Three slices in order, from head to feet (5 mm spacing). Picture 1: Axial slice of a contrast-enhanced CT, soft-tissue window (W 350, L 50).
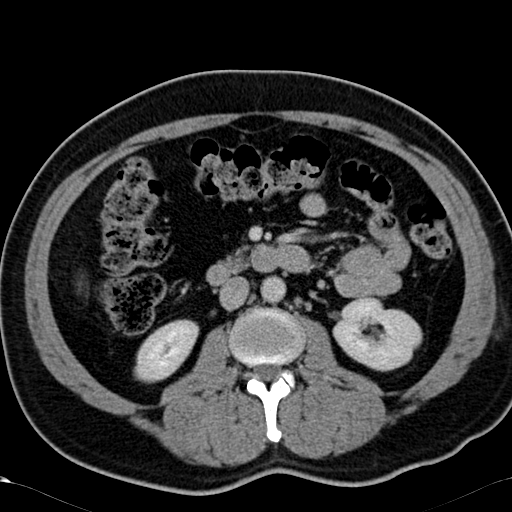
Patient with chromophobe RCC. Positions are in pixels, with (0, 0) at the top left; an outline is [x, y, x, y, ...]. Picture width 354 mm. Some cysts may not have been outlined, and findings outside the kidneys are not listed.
| Finding | Details | Position |
|---|---|---|
| Right kidney | 56 × 31 mm, averaging 130 HU | outline [181, 319, 193, 321, 199, 330, 190, 353, 173, 373, 153, 382, 144, 382, 134, 376, 133, 370, 137, 352, 145, 338, 155, 330, 171, 321] |
| Left kidney | 62 mm in long axis, about 120 HU | outline [361, 297, 373, 297, 380, 299, 386, 308, 407, 312, 418, 322, 422, 334, 421, 342, 414, 349, 411, 359, 404, 365, 382, 371, 363, 365, 346, 354, 335, 340, 333, 329, 347, 303] |
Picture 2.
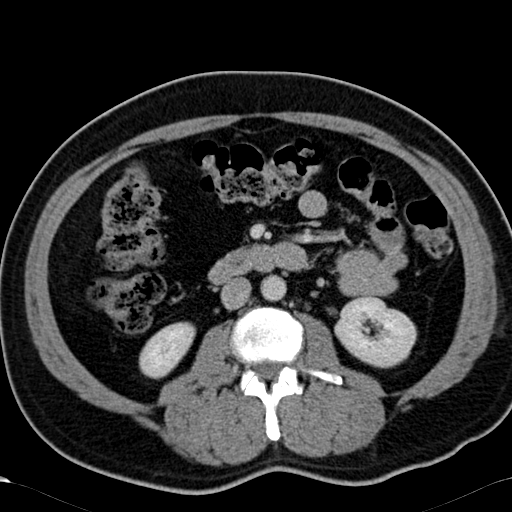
| Finding | Details | Position |
|---|---|---|
| Right kidney | 48 mm in long axis, mean 130 HU | outline [192, 323, 195, 331, 192, 342, 177, 366, 159, 378, 144, 375, 139, 366, 139, 358, 146, 341, 169, 324] |
| Left kidney | 58 mm in long axis, averaging 120 HU | outline [364, 296, 378, 297, 387, 306, 405, 313, 414, 324, 417, 335, 405, 360, 391, 367, 376, 367, 352, 355, 338, 341, 334, 326, 339, 312, 350, 300] |
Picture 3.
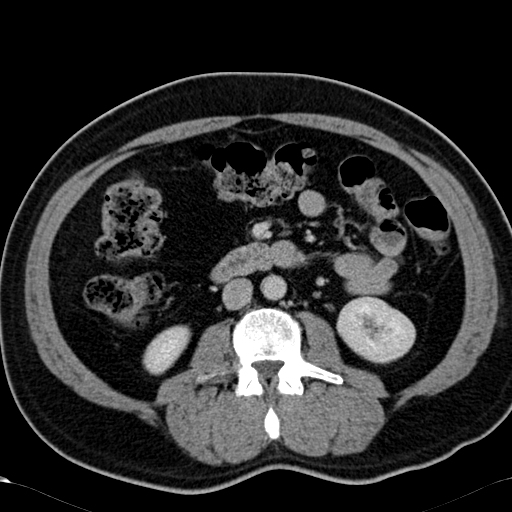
| Finding | Details | Position |
|---|---|---|
| Right kidney | 43 × 22 mm, about 125 HU | outline [187, 325, 191, 334, 189, 341, 173, 365, 159, 374, 146, 371, 142, 359, 147, 345, 152, 338, 170, 326] |
| Left kidney | 56 mm in long axis, averaging 120 HU | outline [357, 297, 380, 298, 411, 320, 415, 331, 414, 341, 406, 354, 384, 363, 370, 361, 355, 353, 338, 335, 336, 324, 339, 311] |